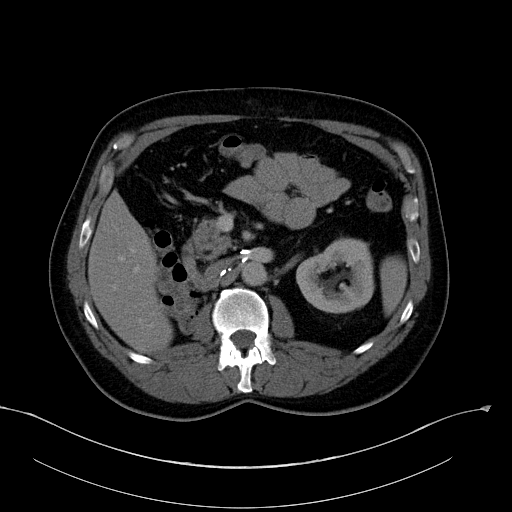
Axial slice of a contrast-enhanced CT (venous phase), soft-tissue window (W 450, L 110).
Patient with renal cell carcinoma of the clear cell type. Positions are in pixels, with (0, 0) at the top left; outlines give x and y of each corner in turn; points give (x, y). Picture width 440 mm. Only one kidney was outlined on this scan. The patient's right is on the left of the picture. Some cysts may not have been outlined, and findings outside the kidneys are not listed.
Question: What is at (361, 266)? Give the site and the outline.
Answer: Left kidney, 7.2 cm in long axis, averaging 100 HU; <outline>340 237 354 238 365 242 373 262 373 292 366 304 351 311 330 312 320 310 307 302 296 281 299 264 322 252</outline>.